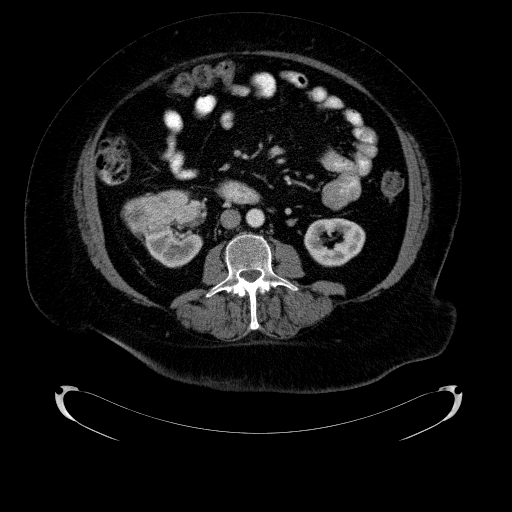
Axial slice of a contrast-enhanced CT, soft-tissue window (W 400, L 90).
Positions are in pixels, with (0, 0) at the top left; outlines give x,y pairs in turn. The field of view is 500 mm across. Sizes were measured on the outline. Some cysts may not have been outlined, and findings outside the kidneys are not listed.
The region outlined for the tumor in the middle part of the right kidney is seen; outline (150,193,156,194,168,204,170,220,156,232,136,236,121,218,121,210,125,202,132,198). The right kidney is seen (7.7 × 5.6 cm); outline (171,189,186,191,191,200,197,201,198,224,192,231,199,234,202,241,198,252,188,263,174,267,164,265,151,256,143,236,160,230,170,220,169,204,157,194). Left kidney: 6.1 × 4.7 cm; outline (341,218,359,225,365,234,362,247,355,256,340,265,326,266,317,262,305,246,307,229,315,221).
Pathology of the tumor in the middle part of the right kidney: clear cell RCC.